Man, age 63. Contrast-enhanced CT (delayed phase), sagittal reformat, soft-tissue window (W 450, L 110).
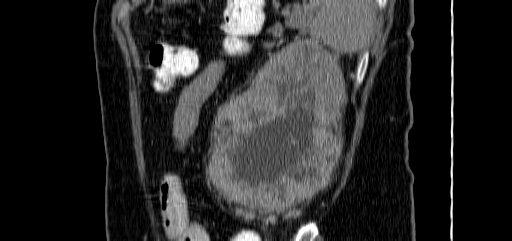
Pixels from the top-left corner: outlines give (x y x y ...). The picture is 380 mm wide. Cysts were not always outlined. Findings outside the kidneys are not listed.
[{"finding": "mass in the left kidney", "details": "137 mm in long axis, mean 70 HU", "outline": "(299 38 312 38 337 57 346 83 346 102 342 111 333 116 331 122 333 132 342 138 342 146 329 183 307 204 298 204 285 212 260 214 228 202 216 192 206 173 210 134 217 108 231 95 247 88 271 53)"}]
The mass in the left kidney proved to be clear cell RCC.